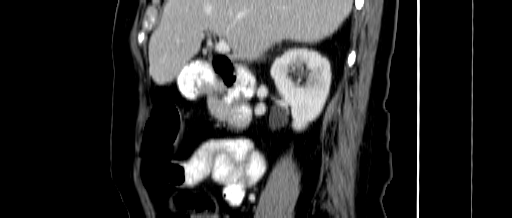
Sagittal reformat of a contrast-enhanced CT, soft-tissue window (W 300, L 70).
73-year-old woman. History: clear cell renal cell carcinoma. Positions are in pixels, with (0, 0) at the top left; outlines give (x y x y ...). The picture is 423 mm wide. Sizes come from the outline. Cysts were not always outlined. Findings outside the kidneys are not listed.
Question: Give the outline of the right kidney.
Answer: Outline (289 48 311 48 328 58 331 74 329 93 318 116 304 129 298 131 292 129 291 126 291 112 283 104 277 93 271 76 271 67 275 58), 70 × 51 mm.